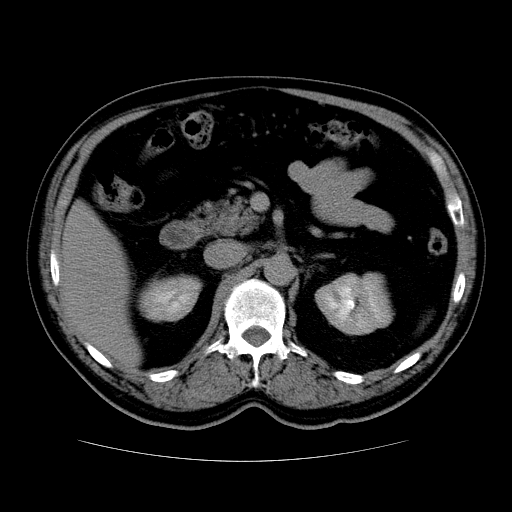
Picture 1: Delayed-phase CT, axial slice, soft-tissue window (W 300, L 70).
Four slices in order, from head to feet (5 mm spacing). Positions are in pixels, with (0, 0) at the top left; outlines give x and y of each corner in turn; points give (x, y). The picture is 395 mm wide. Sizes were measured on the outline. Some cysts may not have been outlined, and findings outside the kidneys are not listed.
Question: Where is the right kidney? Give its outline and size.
Answer: <outline>183 273 196 276 201 281 201 290 192 310 175 322 149 320 137 307 139 292 155 276 160 278</outline>, 54 mm in long axis.
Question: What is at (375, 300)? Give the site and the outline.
Answer: Left kidney, 64 mm in long axis; <outline>369 271 383 274 394 312 392 321 384 328 365 334 346 334 329 324 315 301 314 295 319 287 345 273 360 275</outline>.
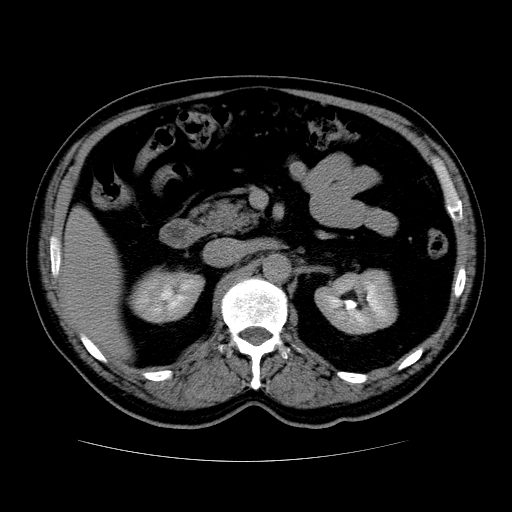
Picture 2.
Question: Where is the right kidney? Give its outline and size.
Answer: <outline>163 266 170 270 183 268 201 274 205 282 202 291 192 310 178 320 160 324 146 321 133 314 127 303 133 285 144 272 154 267</outline>, 63 × 45 mm.
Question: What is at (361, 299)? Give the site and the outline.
Answer: Left kidney, 68 mm in long axis; <outline>368 268 388 271 394 288 398 314 396 321 385 328 360 334 338 330 321 313 314 300 316 289 346 272 359 273</outline>.
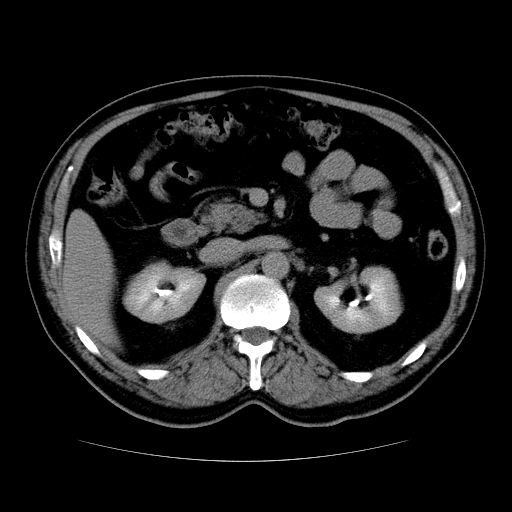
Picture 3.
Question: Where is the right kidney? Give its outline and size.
Answer: <outline>164 260 175 267 188 266 197 269 206 280 192 307 183 316 161 324 150 323 131 314 123 305 123 292 128 281 150 262</outline>, 68 × 48 mm.
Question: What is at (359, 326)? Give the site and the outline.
Answer: Left kidney, 70 × 54 mm; <outline>379 265 393 271 401 297 401 313 395 322 375 331 357 334 336 328 314 301 317 287 328 286 348 271 356 270 359 274 367 266</outline>.
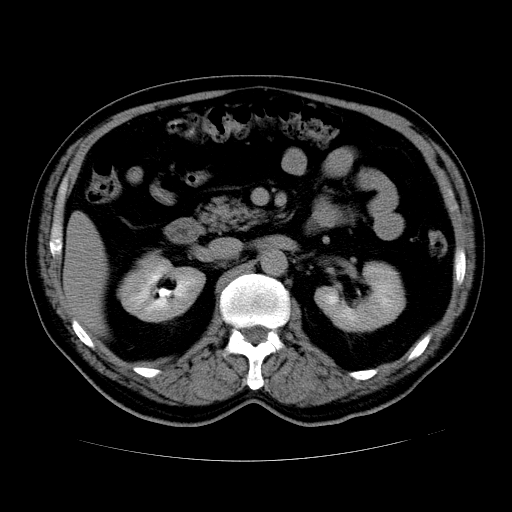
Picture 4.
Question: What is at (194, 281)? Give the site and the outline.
Answer: Right kidney, 70 × 57 mm; <outline>156 249 160 250 162 256 174 266 192 266 201 271 205 277 201 292 185 313 171 320 156 323 143 321 123 308 117 295 125 273 143 254</outline>.
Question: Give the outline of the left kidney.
Answer: <outline>370 261 385 262 394 266 400 275 405 304 393 322 372 331 339 329 314 300 316 288 331 285 333 277 341 284 346 300 357 297 357 288 364 296 366 285 352 280 346 271 354 267 360 275 364 263</outline>, 71 × 56 mm.